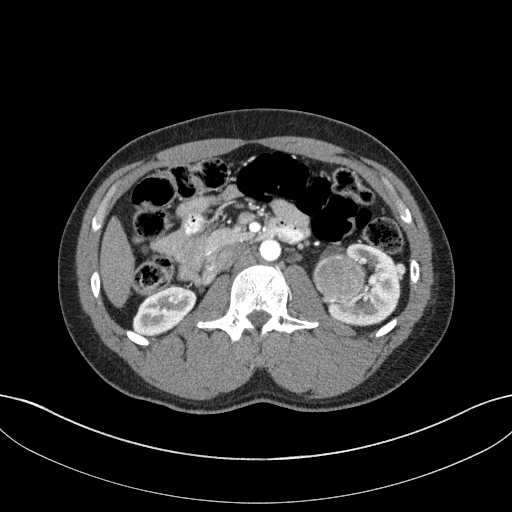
Arterial-phase CT, axial slice, soft-tissue window (W 400, L 40).
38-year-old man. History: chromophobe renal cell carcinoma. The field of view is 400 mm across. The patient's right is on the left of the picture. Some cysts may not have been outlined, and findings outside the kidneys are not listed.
| Finding | Details |
|---|---|
| Right kidney | 55 × 30 mm |
| Tumor in the left kidney | 43 × 38 mm |
| Left kidney | – |